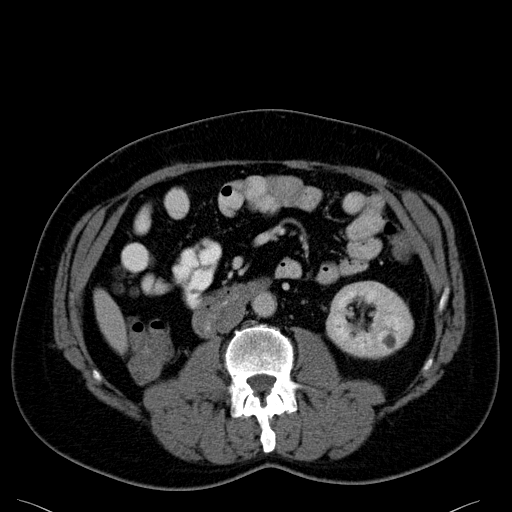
Picture 1: Venous-phase CT, axial slice, soft-tissue window (W 450, L 110).
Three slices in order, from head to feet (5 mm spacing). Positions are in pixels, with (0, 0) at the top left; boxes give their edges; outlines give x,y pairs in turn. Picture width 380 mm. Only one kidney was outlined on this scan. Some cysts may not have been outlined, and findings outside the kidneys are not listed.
Left kidney: 66 × 60 mm; outline (359,281,376,281,395,291,406,302,413,327,403,347,383,358,366,359,349,355,328,339,325,322,334,294,346,285). The picture shows a left renal mass, 12 × 11 mm, about 20 HU; outline (388,333,393,333,395,338,395,345,393,348,387,348,382,343,384,335).
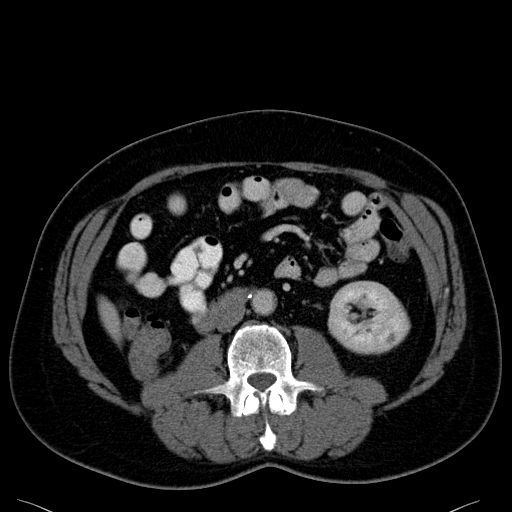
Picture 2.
The left kidney is seen (63 × 56 mm); outline (366,280,384,285,398,299,406,312,410,325,404,339,386,352,379,354,355,353,344,347,329,332,327,320,330,301,335,292,351,282). The outer part of the left renal mass is seen (8 mm in long axis); box (left=387, top=333, right=394, bottom=342).
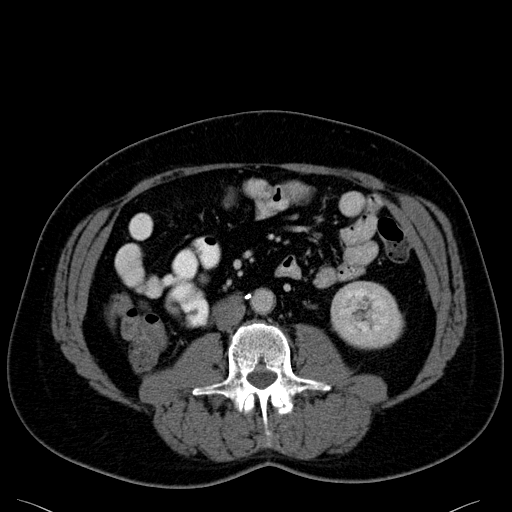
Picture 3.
The left kidney is seen (58 × 50 mm, averaging 160 HU); outline (354,281,369,281,384,286,393,295,404,324,399,337,389,345,376,349,359,349,348,344,331,325,330,306,335,292).